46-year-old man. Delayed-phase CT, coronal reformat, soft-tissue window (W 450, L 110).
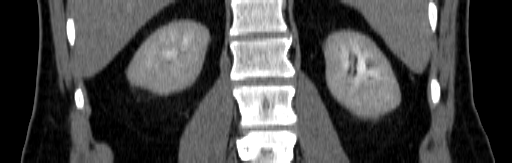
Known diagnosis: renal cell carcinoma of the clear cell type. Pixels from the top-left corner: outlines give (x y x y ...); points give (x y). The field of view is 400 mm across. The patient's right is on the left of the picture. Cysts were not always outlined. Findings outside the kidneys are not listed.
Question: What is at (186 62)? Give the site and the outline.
Answer: Right kidney, 76 × 52 mm, mean 130 HU; outline (176 19 191 19 206 26 210 39 204 54 204 63 195 82 189 88 172 95 154 95 147 89 133 88 128 83 126 71 134 52 147 35 159 26).
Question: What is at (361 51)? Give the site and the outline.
Answer: Left kidney, 79 × 52 mm, averaging 135 HU; outline (350 29 362 32 372 39 389 62 396 77 400 94 397 107 377 120 363 120 354 117 333 98 326 84 323 49 325 39 330 32).